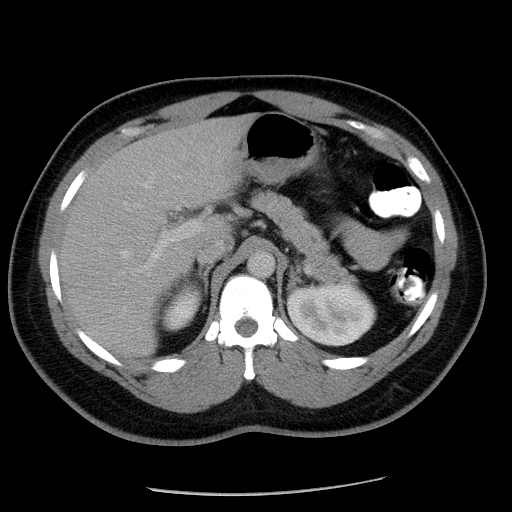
Picture 1: Contrast-enhanced CT (venous phase), axial slice, soft-tissue window (W 360, L 60).
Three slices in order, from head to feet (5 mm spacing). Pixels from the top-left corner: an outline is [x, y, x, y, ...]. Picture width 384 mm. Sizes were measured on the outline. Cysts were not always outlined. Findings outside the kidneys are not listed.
[{"finding": "right kidney", "details": "39 mm in long axis, mean 110 HU", "outline": "[186, 287, 191, 287, 199, 291, 201, 298, 200, 303, 188, 325, 174, 331, 164, 329, 162, 323, 162, 315, 170, 299]"}, {"finding": "left kidney", "details": "68 × 48 mm, mean 130 HU", "outline": "[349, 284, 366, 293, 374, 306, 375, 319, 369, 329, 350, 343, 335, 346, 316, 342, 302, 334, 289, 317, 287, 299, 294, 289, 312, 285]"}]
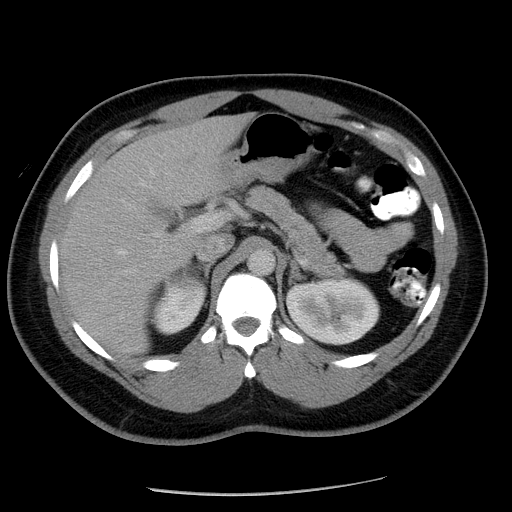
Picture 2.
[{"finding": "right kidney", "details": "50 × 33 mm, mean 130 HU", "outline": "[170, 281, 184, 289, 202, 282, 206, 290, 204, 301, 190, 325, 172, 334, 157, 332, 152, 323, 153, 308, 166, 282]"}, {"finding": "edge of the mass in the upper pole of the right kidney", "details": "22 × 14 mm", "outline": "[187, 270, 191, 274, 196, 276, 200, 282, 197, 283, 194, 286, 184, 288, 174, 284, 171, 281, 173, 276, 175, 273]"}, {"finding": "left kidney", "details": "72 × 50 mm, mean 120 HU", "outline": "[354, 279, 372, 292, 378, 303, 379, 315, 375, 325, 356, 340, 343, 344, 321, 342, 306, 334, 292, 320, 286, 304, 288, 289, 296, 284, 319, 280]"}]
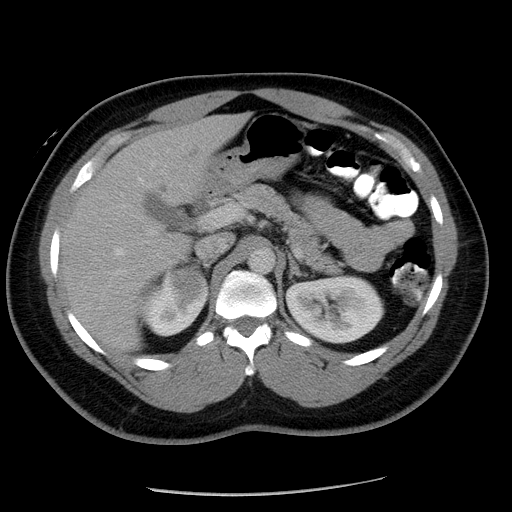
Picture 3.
[{"finding": "right kidney", "details": "mean 130 HU", "outline": "[166, 272, 171, 272, 170, 282, 173, 289, 184, 298, 197, 295, 205, 279, 207, 297, 200, 313, 189, 326, 178, 333, 163, 336, 154, 333, 146, 325, 142, 317, 145, 300]"}, {"finding": "mass in the upper pole of the right kidney", "details": "26 × 25 mm, averaging 65 HU", "outline": "[188, 265, 194, 265, 199, 267, 204, 278, 204, 283, 197, 295, 192, 297, 185, 297, 179, 295, 173, 288, 171, 282, 171, 273, 172, 271]"}, {"finding": "left kidney", "details": "75 × 52 mm", "outline": "[357, 277, 373, 286, 382, 302, 383, 313, 372, 330, 355, 340, 343, 343, 324, 341, 306, 332, 291, 315, 285, 297, 290, 285, 324, 278]"}]
Pathology of the mass in the upper pole of the right kidney: papillary renal cell carcinoma.